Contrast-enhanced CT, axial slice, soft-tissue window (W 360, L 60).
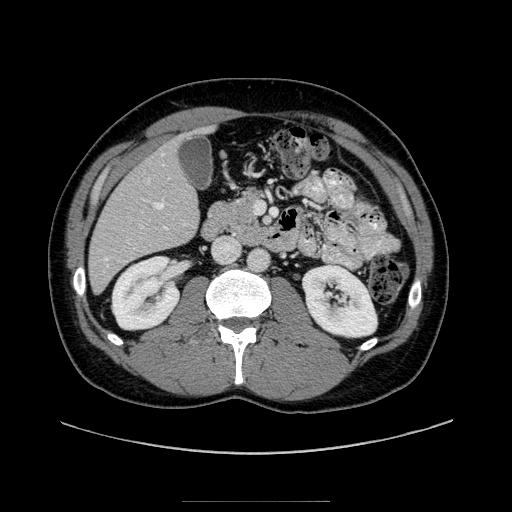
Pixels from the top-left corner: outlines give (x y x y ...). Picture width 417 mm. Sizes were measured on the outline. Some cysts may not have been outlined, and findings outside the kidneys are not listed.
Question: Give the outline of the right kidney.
Answer: Outline (155 256 167 257 180 294 176 305 157 325 138 330 122 329 111 309 111 294 117 278 134 263), 6.9 × 5.2 cm, averaging 160 HU.
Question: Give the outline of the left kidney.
Answer: Outline (323 265 339 266 354 274 366 287 378 322 375 331 365 336 347 337 322 329 309 312 302 285 303 276 309 270), 7.4 × 5.0 cm.